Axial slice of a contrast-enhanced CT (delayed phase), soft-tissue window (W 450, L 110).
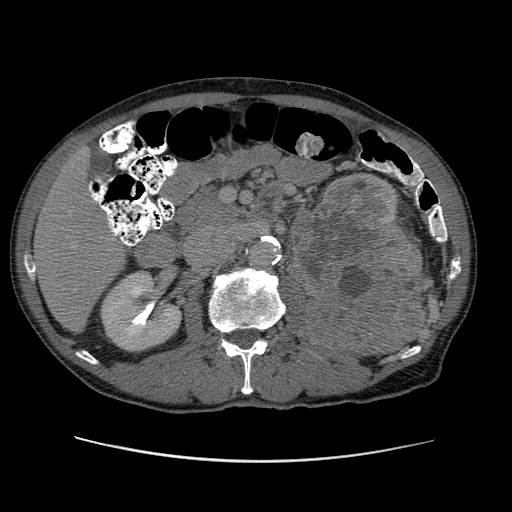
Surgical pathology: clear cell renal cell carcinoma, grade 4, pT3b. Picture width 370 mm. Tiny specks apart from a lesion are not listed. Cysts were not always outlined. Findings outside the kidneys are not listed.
The picture shows the right kidney, 60 × 59 mm. The picture shows a left renal mass, 134 × 96 mm. The left kidney is seen.